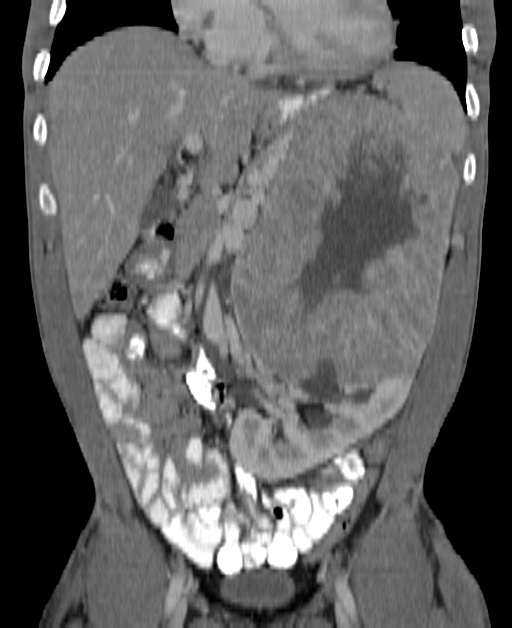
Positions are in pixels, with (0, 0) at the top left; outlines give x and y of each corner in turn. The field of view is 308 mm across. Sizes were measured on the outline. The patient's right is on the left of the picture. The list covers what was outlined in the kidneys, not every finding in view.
FINDINGS:
1. The picture shows the left kidney, <outline>390 379 412 380 403 407 376 432 296 477 287 477 279 482 264 482 237 466 229 452 229 434 238 410 258 408 258 380 259 384 271 384 293 394 304 394 312 400 297 405 305 423 309 410 316 409 321 413 323 405 337 402 347 389 368 389</outline>.
2. Region outlined for the tumor in the left kidney: <outline>336 90 360 90 367 95 380 95 400 106 420 125 428 137 451 155 458 176 458 188 451 210 449 231 446 236 433 332 424 350 417 372 411 378 390 378 384 383 375 383 368 388 347 388 336 402 318 403 304 394 294 393 271 383 262 383 254 376 252 355 239 332 229 297 231 275 235 258 243 248 249 231 257 223 262 212 265 191 278 162 278 140 287 133 302 111 315 101</outline>.
IMPRESSION: The tumor in the left kidney proved to be chromophobe RCC.
Coronal reformat of a contrast-enhanced CT, soft-tissue window.